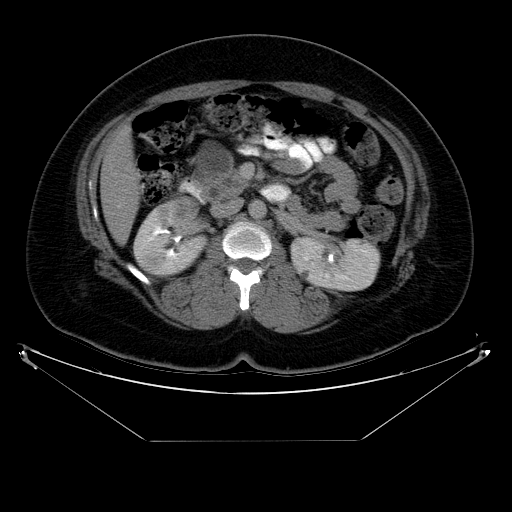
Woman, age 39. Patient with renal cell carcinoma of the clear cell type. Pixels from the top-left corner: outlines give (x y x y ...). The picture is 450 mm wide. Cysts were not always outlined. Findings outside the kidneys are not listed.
| Finding | Details | Position |
|---|---|---|
| Right kidney | 7.3 cm in long axis, about 135 HU | outline (183 198 189 202 195 213 197 235 202 243 200 254 194 264 176 274 151 274 139 266 134 257 133 246 137 232 155 207 166 201) |
| Left kidney | 8.2 cm in long axis, mean 135 HU | outline (301 236 333 236 343 240 358 238 378 249 380 265 375 280 367 288 355 291 323 288 306 282 308 271 297 273 291 260 290 245 294 239) |
Contrast-enhanced CT, axial slice, soft-tissue window (W 400, L 90).